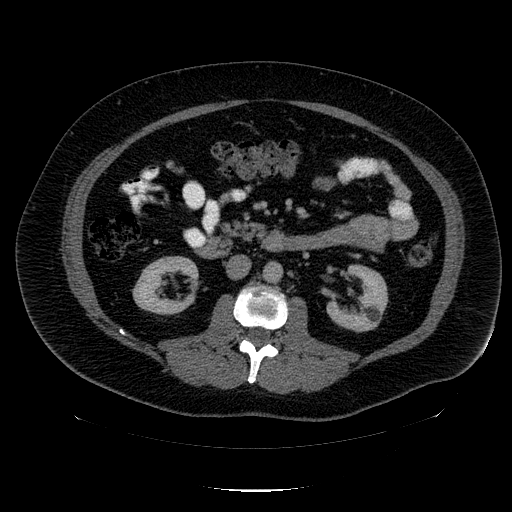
Contrast-enhanced CT, axial slice, soft-tissue window.
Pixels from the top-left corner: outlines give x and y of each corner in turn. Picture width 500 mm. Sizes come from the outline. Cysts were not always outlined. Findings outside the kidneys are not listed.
- Right kidney: 70 × 56 mm; <outline>170 256 186 257 195 264 198 275 193 302 185 309 166 315 141 309 136 304 132 289 142 270 161 257</outline>
- Left kidney: <outline>353 264 369 267 380 273 385 281 388 302 378 325 374 329 361 332 337 325 326 310 330 299 327 296 331 291 339 295 336 300 340 305 349 308 352 305 358 308 355 298 347 292 349 287 356 296 363 291 359 279 346 277 347 268</outline>
- Left renal cyst: 20 × 15 mm; <outline>372 305 376 306 379 309 380 314 379 320 375 322 371 322 367 319 364 313 363 312 363 308</outline>